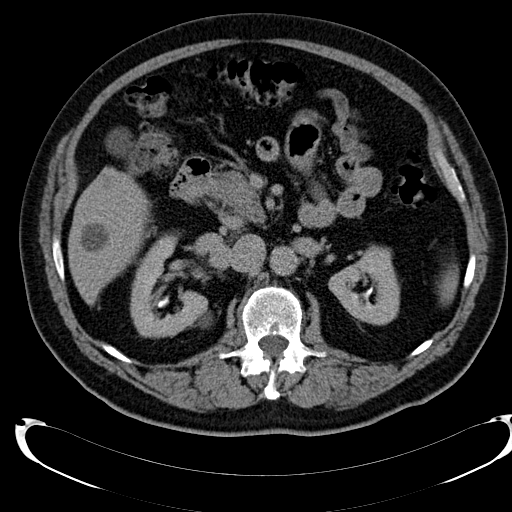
Picture 1: Axial slice of a delayed-phase CT, soft-tissue window (W 360, L 60).
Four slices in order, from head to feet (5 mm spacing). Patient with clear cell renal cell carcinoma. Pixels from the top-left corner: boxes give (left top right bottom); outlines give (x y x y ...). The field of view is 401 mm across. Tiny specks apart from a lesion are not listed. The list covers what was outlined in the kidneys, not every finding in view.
The right kidney is seen (averaging 80 HU); outline (174 233 178 235 172 254 165 261 163 273 168 272 169 264 173 260 185 260 188 263 183 271 188 276 186 278 175 276 167 283 162 294 169 295 169 303 156 310 162 317 167 313 173 313 176 306 181 306 178 297 178 286 180 284 184 290 195 291 205 296 208 302 207 310 197 316 192 327 173 336 145 337 139 335 130 315 131 284 140 260 151 245 163 234). Left kidney: 64 × 54 mm, averaging 80 HU; outline (372 244 391 250 399 284 397 314 394 319 382 325 352 317 328 288 330 276 359 259 361 252).
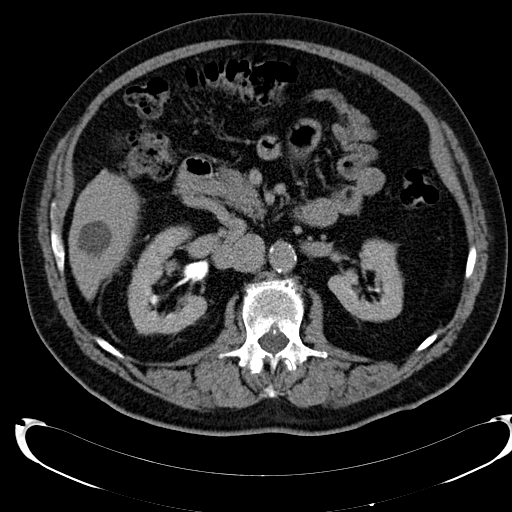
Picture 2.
The right kidney (part 1 of 2) is seen (5 mm in long axis); box (161 280 166 283). The right kidney (part 2 of 2) is seen (about 85 HU); outline (172 226 189 227 192 233 190 240 194 241 201 258 193 258 186 250 177 248 169 259 175 260 181 267 195 261 188 270 194 282 191 292 205 298 207 304 205 312 193 324 174 334 139 333 133 324 127 303 132 272 155 235). The picture shows the left kidney, 66 × 59 mm, mean 80 HU; outline (374 238 395 244 395 260 402 279 403 293 401 309 396 317 379 322 362 320 351 315 328 286 330 277 341 270 353 268 358 277 356 286 360 288 359 295 364 295 369 302 372 301 373 298 377 299 378 294 368 289 368 286 374 286 373 273 367 270 365 277 363 276 359 263 359 253 363 242).
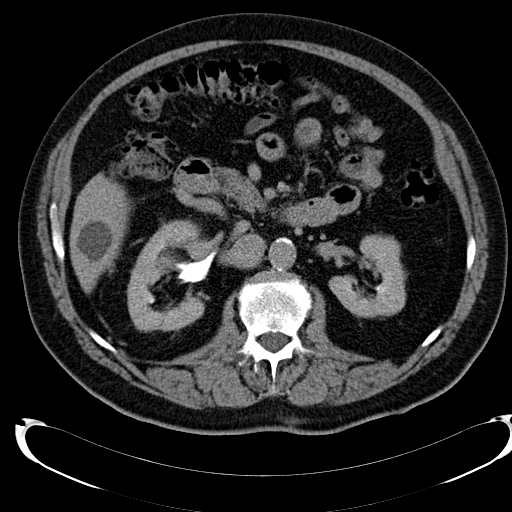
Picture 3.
The right kidney is seen (about 90 HU); outline (177 219 189 220 197 227 200 246 206 254 191 272 194 281 191 294 194 296 198 292 201 295 203 313 190 325 178 330 139 330 134 326 127 306 126 290 130 272 148 238 163 223). The picture shows the outer part of the right renal mass, 17 mm in long axis; outline (163 250 166 250 171 251 173 255 175 256 177 259 173 267 164 271 157 266 157 262 161 252). The picture shows the left kidney (part 1 of 2), 5 × 4 mm; box (351 253 355 258). The left kidney (part 2 of 2) is seen (69 × 60 mm, mean 80 HU); outline (369 235 391 236 400 246 399 260 406 275 405 303 400 311 392 315 356 316 339 302 329 288 328 282 334 276 349 274 356 278 358 286 364 289 365 295 375 293 374 287 382 279 380 275 374 277 371 270 359 267 358 261 362 254 359 248 360 241).
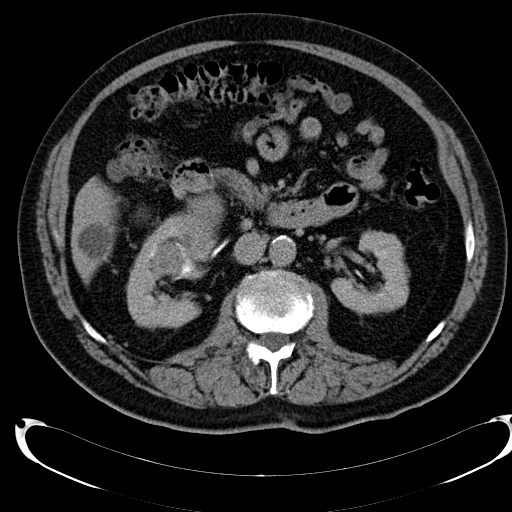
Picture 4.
Edge of the right renal mass (part 1 of 2): 10 × 8 mm; box (136 209 148 218). The picture shows the edge of the right renal mass (part 2 of 2), 80 × 40 mm; outline (209 192 217 194 222 201 223 216 210 251 202 258 192 258 179 276 154 275 149 261 158 244 168 238 177 239 172 215 186 209 194 198). The right kidney (part 1 of 2) is seen (about 80 HU); outline (172 215 176 239 174 240 168 237 158 244 148 260 149 269 154 275 162 277 167 283 160 285 157 282 159 290 172 298 184 291 191 292 195 295 192 300 200 306 200 312 179 327 142 327 136 325 129 313 126 284 130 269 145 239). Right kidney (part 2 of 2): outline (209 253 208 258 201 263 203 269 200 278 194 280 171 281 170 277 180 276 192 258 202 258). The picture shows the left kidney (part 1 of 3), box (354 269 362 278). The picture shows the left kidney (part 2 of 3), outline (350 251 371 262 375 270 374 272 369 271 365 267 352 261 349 257). The left kidney (part 3 of 3) is seen (averaging 80 HU); outline (368 230 393 234 403 246 408 269 409 291 406 302 387 312 359 314 338 301 330 284 336 278 347 276 343 268 345 264 356 282 369 289 377 283 383 282 372 254 361 252 358 244 362 233).